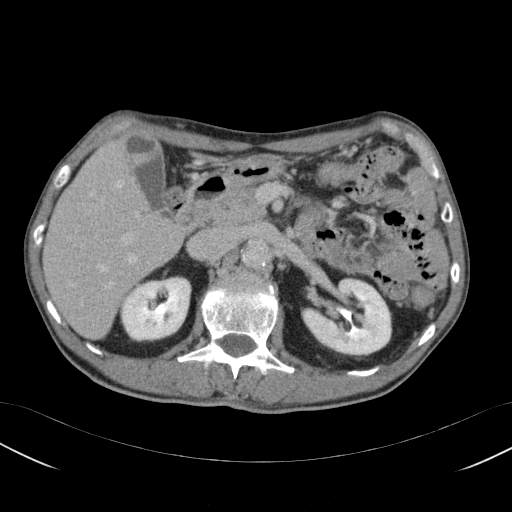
Picture 1: Axial slice of a contrast-enhanced CT, soft-tissue window (W 400, L 50).
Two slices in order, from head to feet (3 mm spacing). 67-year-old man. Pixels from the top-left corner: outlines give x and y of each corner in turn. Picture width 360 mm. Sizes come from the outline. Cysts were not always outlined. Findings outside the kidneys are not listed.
The right kidney is seen (5.8 cm in long axis, mean 165 HU); <outline>172 276 186 277 191 286 187 315 179 330 154 340 131 339 120 321 120 307 126 295 148 280</outline>. The picture shows the left kidney, 6.6 × 5.4 cm; <outline>343 278 363 280 380 293 388 308 391 326 389 340 379 350 366 355 337 352 322 345 312 335 302 318 302 309 315 306 322 299 337 301 328 291</outline>.
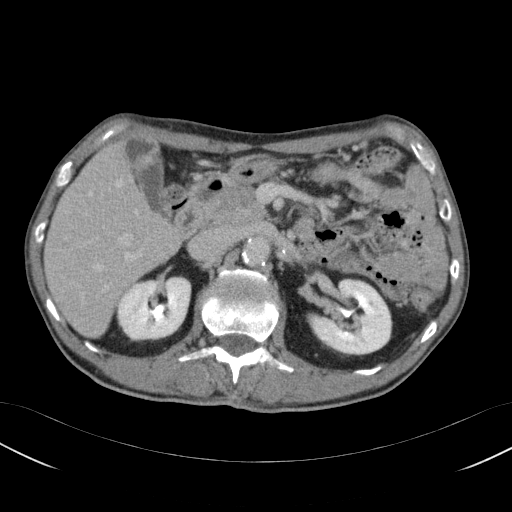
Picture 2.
Right kidney: 5.9 × 4.5 cm, averaging 165 HU; <outline>186 277 191 286 186 316 176 332 162 338 133 340 123 333 118 324 116 311 120 298 128 288 148 279</outline>. The picture shows the left kidney, 6.1 × 5.3 cm; <outline>341 279 362 280 378 291 386 304 391 321 390 336 378 350 364 354 342 353 327 347 312 332 307 315 310 312 322 314 323 309 319 305 321 300</outline>.